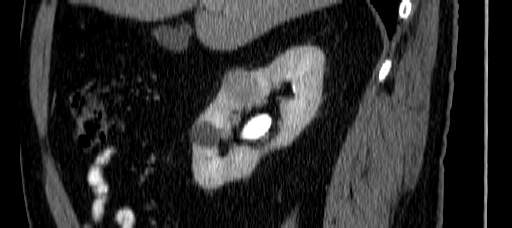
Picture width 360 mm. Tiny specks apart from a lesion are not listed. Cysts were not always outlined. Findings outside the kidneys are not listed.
A right renal cyst is seen (2.2 × 2.0 cm, mean 30 HU). The picture shows the right kidney (part 1 of 2). Right kidney (part 2 of 2). A tumor in the right kidney is seen (3.5 × 3.1 cm, about 115 HU).
Pathology of the tumor in the right kidney: renal cell carcinoma of the clear cell type.
Contrast-enhanced CT (delayed phase), sagittal reformat, soft-tissue window (W 450, L 110).